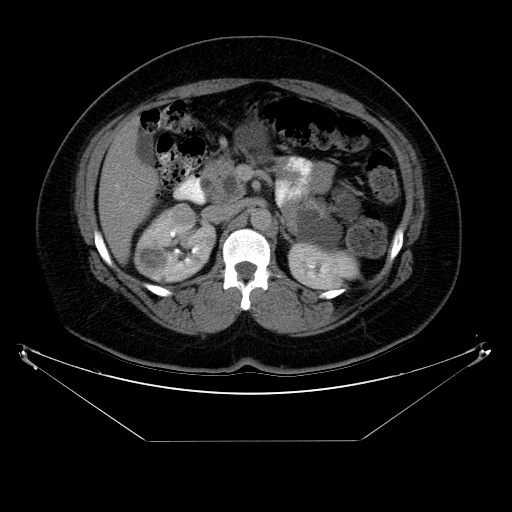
TECHNIQUE: Contrast-enhanced CT, axial slice, soft-tissue window (W 400, L 90).
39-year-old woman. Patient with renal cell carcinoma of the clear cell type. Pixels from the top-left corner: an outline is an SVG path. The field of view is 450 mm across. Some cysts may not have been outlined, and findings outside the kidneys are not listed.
FINDINGS:
1. Right kidney: 7.6 × 6.2 cm; outline M180 204L187 205L215 230L216 239L209 258L201 270L183 281L155 282L141 273L155 275L164 270L167 254L159 247H144L135 257L137 242L158 214Z.
2. The left kidney is seen (6.7 × 3.8 cm, about 135 HU); outline M304 242L327 251L346 250L357 258L360 276L340 288H311L292 275L289 269V249L294 243Z.